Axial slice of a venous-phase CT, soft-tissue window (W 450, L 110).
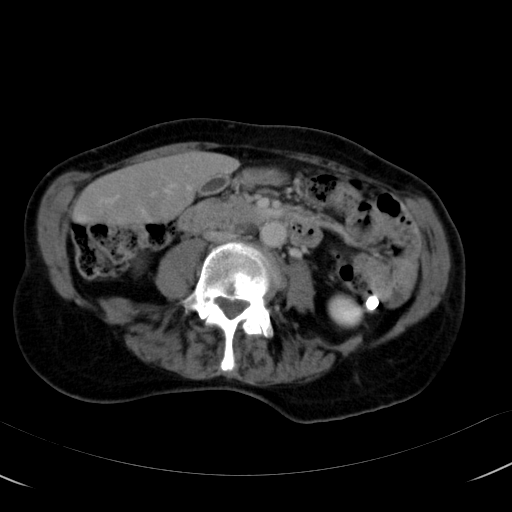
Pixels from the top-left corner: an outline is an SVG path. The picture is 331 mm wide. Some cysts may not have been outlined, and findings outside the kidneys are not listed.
[{"finding": "left kidney", "details": "26 × 21 mm", "outline": "M336 293H343L354 298L356 302L362 306L363 310V318L361 324L349 328L341 327L334 324L329 317L327 310L328 300Z"}]